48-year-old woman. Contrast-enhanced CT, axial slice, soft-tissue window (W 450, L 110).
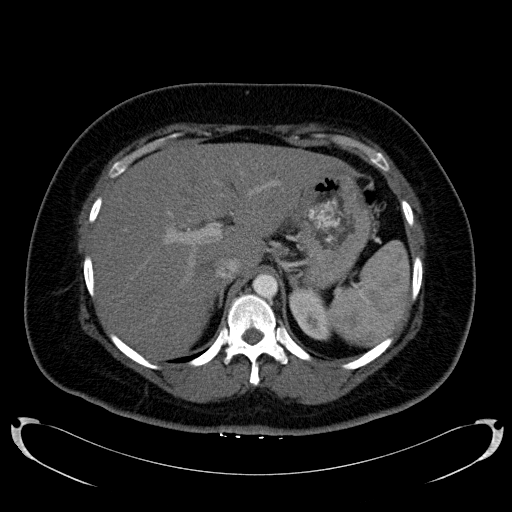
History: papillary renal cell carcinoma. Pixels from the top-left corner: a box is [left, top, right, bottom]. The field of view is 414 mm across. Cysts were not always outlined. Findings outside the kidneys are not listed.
- Left kidney: 50 mm in long axis, averaging 145 HU; box [288, 288, 331, 340]